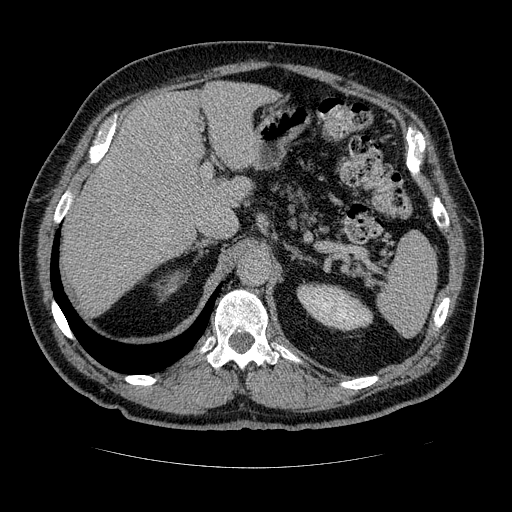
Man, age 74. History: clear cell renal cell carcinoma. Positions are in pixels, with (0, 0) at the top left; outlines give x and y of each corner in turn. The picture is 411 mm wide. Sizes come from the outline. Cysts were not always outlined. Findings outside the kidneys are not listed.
| Finding | Details | Position |
|---|---|---|
| Right kidney | averaging 25 HU | <outline>176 270 181 271 183 273 183 277 177 291 168 295 163 300 159 300 157 294 156 290 152 284 165 275</outline> |
| Left kidney | 67 mm in long axis, mean 105 HU | <outline>305 282 339 286 368 306 373 319 367 326 343 331 328 327 307 314 297 297 296 289</outline> |
Delayed-phase CT, axial slice, soft-tissue window (W 350, L 50).